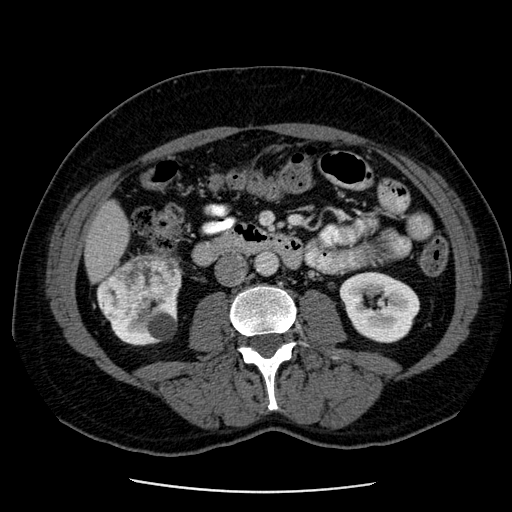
Picture 1: Contrast-enhanced CT, axial slice, soft-tissue window (W 450, L 110).
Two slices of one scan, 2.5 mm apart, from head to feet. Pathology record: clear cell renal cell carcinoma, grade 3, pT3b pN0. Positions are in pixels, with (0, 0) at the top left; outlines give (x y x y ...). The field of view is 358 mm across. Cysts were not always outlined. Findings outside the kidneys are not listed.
A right renal mass is seen (6.4 × 3.8 cm, about 160 HU); outline (145 253 175 257 181 275 180 284 171 296 152 301 147 309 129 318 109 319 103 315 96 299 96 288 116 268 133 256). The picture shows the right kidney, outline (180 285 177 296 177 321 171 314 160 310 152 314 146 323 149 335 161 341 146 345 133 345 121 341 115 335 105 316 109 320 129 318 147 309 152 302 172 296). A right renal cyst is seen (2.1 × 2.1 cm, about 15 HU); outline (160 311 163 311 173 316 176 321 176 328 172 338 166 340 161 340 151 337 149 334 147 328 147 323 151 315). The picture shows the left kidney, 5.8 × 4.7 cm; outline (378 272 409 285 417 296 419 307 408 333 392 342 375 341 360 334 347 315 340 296 340 287 344 281 358 273).
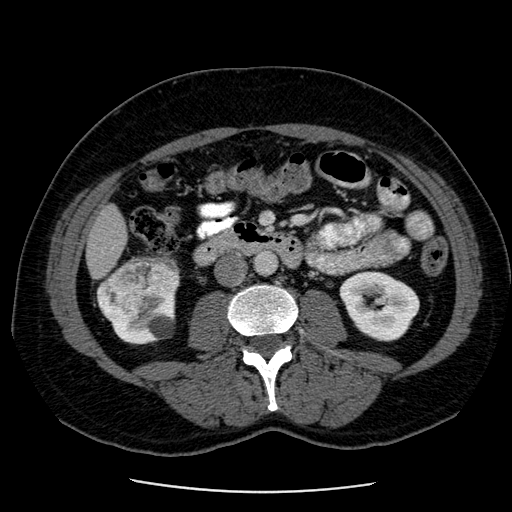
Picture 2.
The picture shows a right renal mass, 6.3 × 3.5 cm, mean 165 HU; outline (134 256 173 258 179 276 174 291 153 299 146 309 128 319 109 319 102 313 96 301 96 288 124 262). Right kidney: outline (179 283 175 295 175 320 165 313 156 313 146 324 150 334 159 340 133 344 124 342 115 334 106 317 110 320 131 318 146 309 154 299 174 291). The picture shows a right renal cyst, 2.0 × 1.8 cm, averaging 20 HU; outline (165 314 175 320 172 337 159 339 150 334 147 324 152 315). Left kidney: 5.7 × 4.6 cm; outline (376 271 409 285 417 296 419 305 408 329 399 338 388 341 374 339 359 331 340 296 340 287 345 279 359 272).